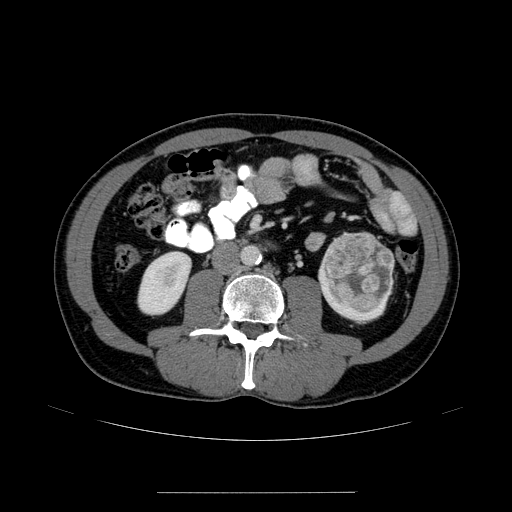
Picture 1: Contrast-enhanced CT, axial slice, soft-tissue window (W 400, L 90).
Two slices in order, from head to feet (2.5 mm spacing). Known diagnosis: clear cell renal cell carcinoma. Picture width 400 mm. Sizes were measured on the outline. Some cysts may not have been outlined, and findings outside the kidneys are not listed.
- Right kidney: 5.8 × 3.5 cm
- Left kidney
- Mass in the left kidney: 6.6 cm in long axis
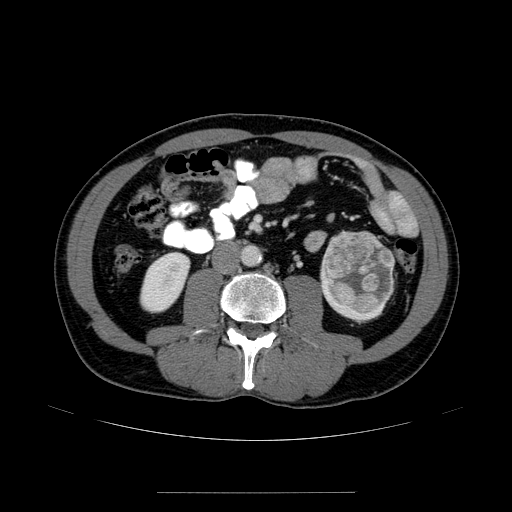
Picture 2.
- Right kidney: 5.5 cm in long axis
- Left kidney
- Mass in the left kidney: 6.8 cm in long axis